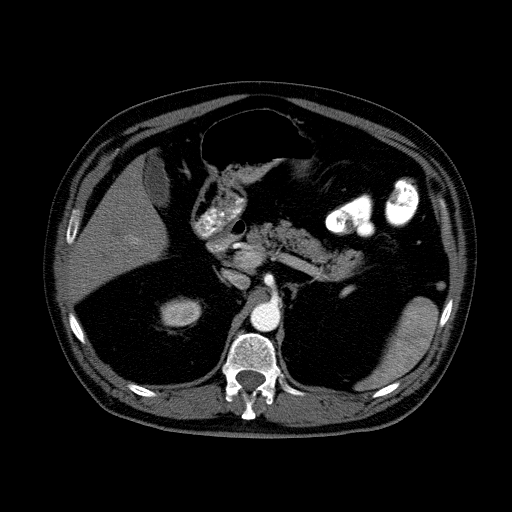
Contrast-enhanced CT, axial slice, soft-tissue window (W 400, L 90).
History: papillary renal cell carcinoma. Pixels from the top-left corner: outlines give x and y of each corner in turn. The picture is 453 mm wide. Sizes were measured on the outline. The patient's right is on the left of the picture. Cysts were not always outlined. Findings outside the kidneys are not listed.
The right kidney is seen (37 × 25 mm); <outline>186 298 197 301 201 308 201 313 197 320 190 324 178 326 168 325 163 324 161 319 160 307 164 303 174 299</outline>.